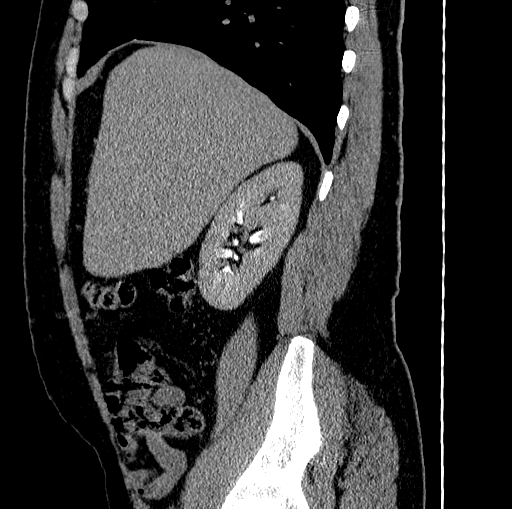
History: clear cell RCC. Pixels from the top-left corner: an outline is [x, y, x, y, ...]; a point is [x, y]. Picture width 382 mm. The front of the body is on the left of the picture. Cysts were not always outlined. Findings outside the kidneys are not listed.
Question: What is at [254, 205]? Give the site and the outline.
Answer: Right kidney, 12.5 cm in long axis; outline [296, 162, 303, 172, 302, 198, 297, 223, 289, 242, 274, 267, 239, 306, 226, 310, 215, 308, 202, 296, 197, 282, 201, 244, 215, 215, 230, 194, 248, 179, 276, 163].
Sagittal reformat of a contrast-enhanced CT (delayed phase), soft-tissue window.